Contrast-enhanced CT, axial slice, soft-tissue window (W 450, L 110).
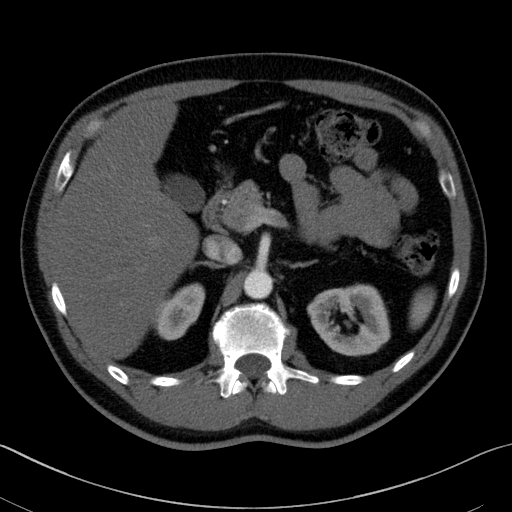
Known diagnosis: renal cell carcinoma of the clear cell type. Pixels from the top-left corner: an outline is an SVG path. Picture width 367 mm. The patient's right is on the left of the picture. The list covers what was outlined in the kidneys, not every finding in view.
FINDINGS:
1. Right kidney: 4.8 × 2.9 cm, about 115 HU; outline M192 282H198L203 287L205 296L196 321L177 339L167 340L160 338L154 328L159 304L178 289Z.
2. The left kidney is seen (6.3 cm in long axis, averaging 105 HU); outline M357 284L367 285L378 290L384 303L389 323V338L373 353L351 356L338 353L326 345L314 329L307 310L309 303L315 295L325 290Z.